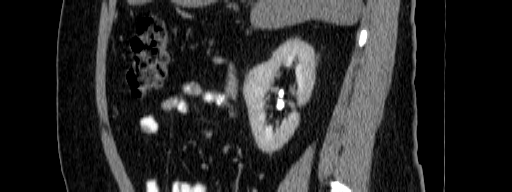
Contrast-enhanced CT, sagittal reformat, soft-tissue window.
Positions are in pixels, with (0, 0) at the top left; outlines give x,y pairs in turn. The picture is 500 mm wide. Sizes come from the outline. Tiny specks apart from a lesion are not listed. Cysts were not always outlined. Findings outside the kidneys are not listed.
- Right kidney: outline (297,36,310,44,315,51,315,83,309,101,297,108,299,124,291,137,279,150,266,153,257,147,251,132,243,94,244,79,247,72,266,60,280,44)